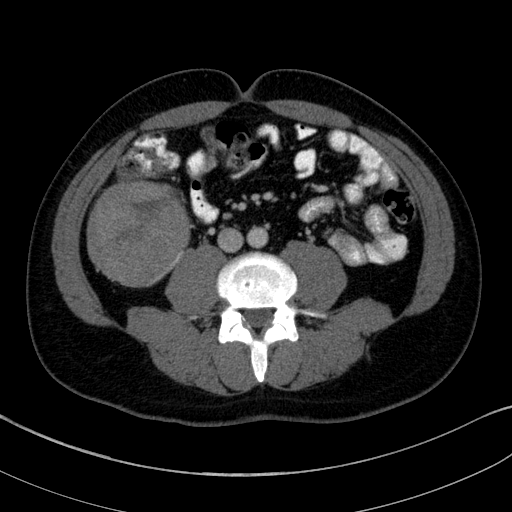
Contrast-enhanced CT (venous phase), axial slice, soft-tissue window (W 450, L 110), mean of 3 thin slices.
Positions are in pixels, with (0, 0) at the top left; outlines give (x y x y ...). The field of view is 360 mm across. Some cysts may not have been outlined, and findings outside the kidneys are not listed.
A tumor in the right kidney is seen (80 mm in long axis, about 75 HU); outline (145 180 169 184 181 192 185 200 183 206 191 225 189 241 174 267 149 286 133 287 112 281 95 268 87 252 87 222 95 200 102 190 118 182).
The tumor in the right kidney proved to be chromophobe RCC.